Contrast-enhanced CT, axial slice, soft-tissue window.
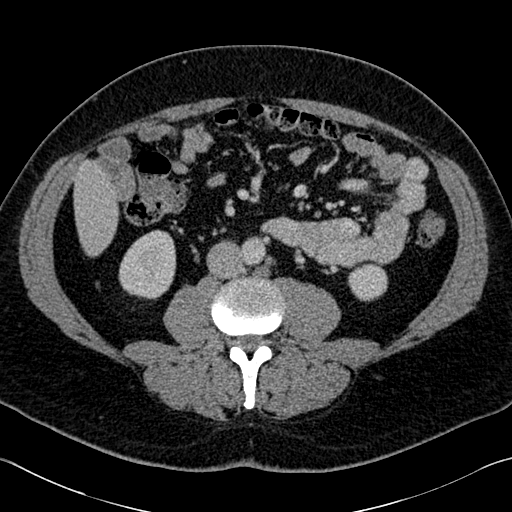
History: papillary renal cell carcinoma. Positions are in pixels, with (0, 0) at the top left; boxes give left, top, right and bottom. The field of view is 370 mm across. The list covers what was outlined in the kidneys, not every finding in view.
The right kidney is seen (5.2 cm in long axis); <box>119 230 175 298</box>. Left kidney: 2.9 × 2.7 cm; <box>349 265 386 300</box>.